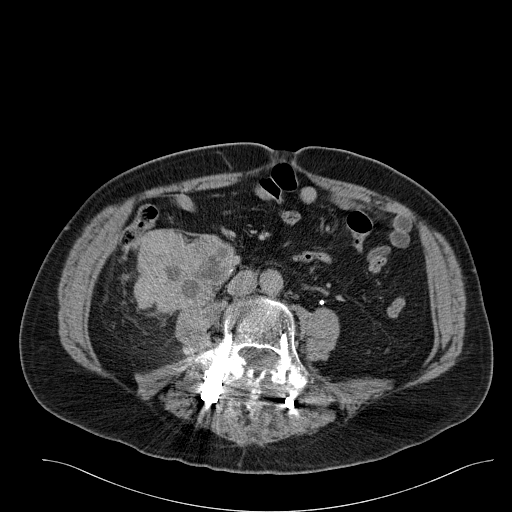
Picture 1: Axial slice of a delayed-phase CT, soft-tissue window (W 400, L 50).
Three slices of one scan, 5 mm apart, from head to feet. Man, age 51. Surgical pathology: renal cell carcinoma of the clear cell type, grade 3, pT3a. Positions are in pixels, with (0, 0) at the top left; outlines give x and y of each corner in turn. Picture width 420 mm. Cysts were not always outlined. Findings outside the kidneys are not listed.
A mass in the right kidney is seen (93 mm in long axis); <outline>177 230 190 242 200 235 214 235 229 243 239 257 234 271 221 284 213 299 201 307 188 307 164 314 157 311 154 306 139 308 134 297 134 285 139 273 137 256 140 241 144 233 149 231</outline>.
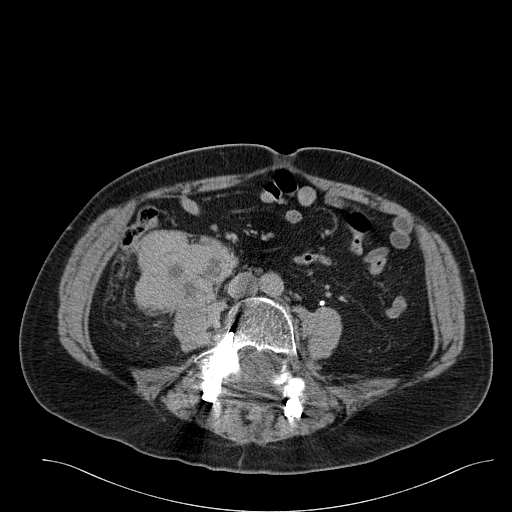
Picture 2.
A mass in the right kidney is seen (92 × 69 mm); <outline>155 230 175 230 186 233 189 243 196 242 203 237 212 238 230 247 238 262 229 277 216 286 216 297 209 303 172 312 144 311 134 300 134 287 141 274 137 252 144 236</outline>.
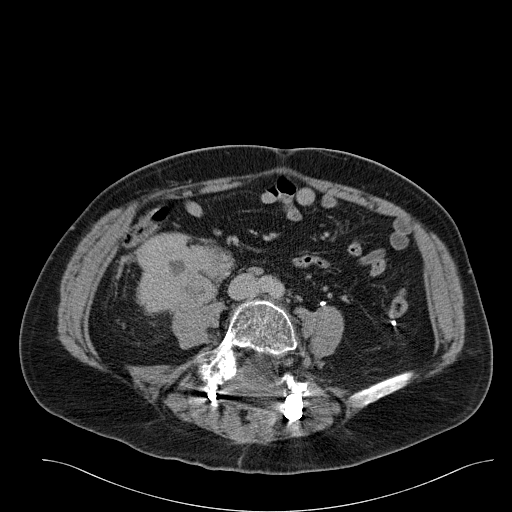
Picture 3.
Mass in the right kidney: 87 × 67 mm; <outline>176 232 186 236 187 246 205 245 211 241 229 252 233 265 229 275 216 282 217 293 209 302 174 311 149 313 137 302 136 289 143 271 135 253 145 240 161 233</outline>.